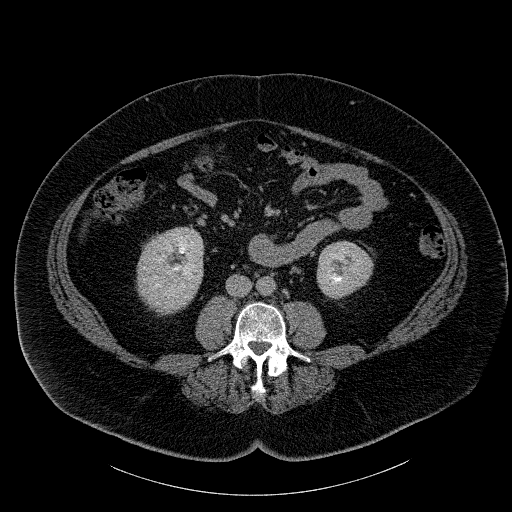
Delayed-phase CT, axial slice, soft-tissue window (W 360, L 60).
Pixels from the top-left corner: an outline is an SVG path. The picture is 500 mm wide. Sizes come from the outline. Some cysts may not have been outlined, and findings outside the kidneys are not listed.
- Right kidney: 93 mm in long axis; outline M175 227H191L200 233L203 242V275L200 285L186 308L159 316L148 309L135 289L136 267L142 247L156 234Z
- Left kidney: 60 × 55 mm; outline M345 240L361 247L371 257L372 274L365 285L342 298L332 299L325 296L318 286V260L324 247L333 242Z